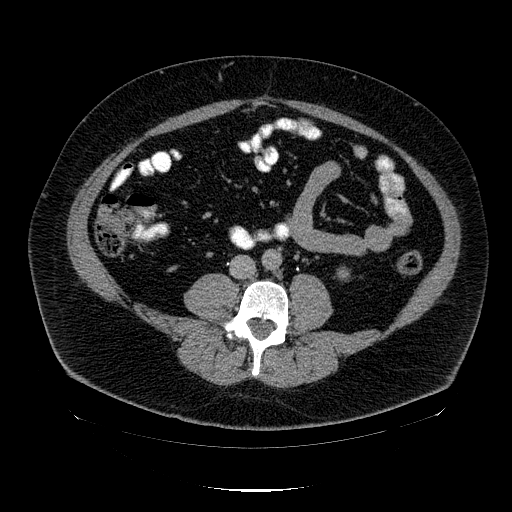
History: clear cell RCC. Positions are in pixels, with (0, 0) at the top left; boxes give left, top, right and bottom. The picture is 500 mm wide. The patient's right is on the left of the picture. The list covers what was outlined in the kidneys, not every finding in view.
- Left kidney: 17 × 15 mm, about 35 HU; <box>336 266 350 281</box>
Axial slice of a contrast-enhanced CT, soft-tissue window (W 360, L 60).